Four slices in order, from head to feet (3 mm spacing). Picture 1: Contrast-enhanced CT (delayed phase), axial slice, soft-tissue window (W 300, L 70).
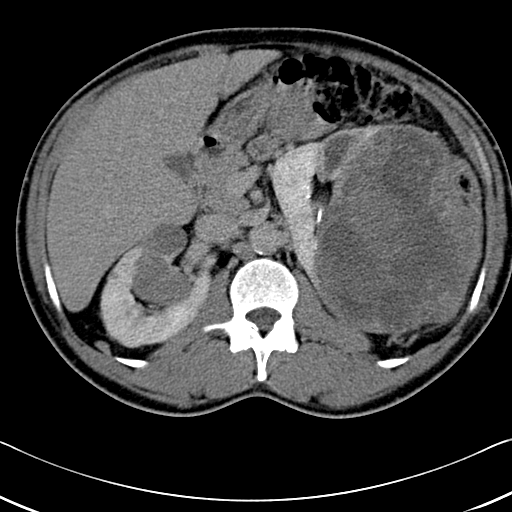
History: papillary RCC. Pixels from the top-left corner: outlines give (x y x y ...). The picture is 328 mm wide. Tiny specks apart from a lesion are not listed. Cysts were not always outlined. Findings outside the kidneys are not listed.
The picture shows the right kidney, outline (141 243 142 251 132 269 130 288 137 301 144 307 148 304 166 308 185 299 190 294 191 283 180 268 185 262 200 263 207 268 211 279 205 300 194 320 178 334 160 343 134 348 125 347 109 337 102 321 99 304 106 277 120 257). The picture shows the left kidney, outline (328 137 322 151 322 170 333 181 322 183 316 177 313 178 312 198 323 194 327 200 315 225 310 276 298 263 270 173 275 160 290 147 320 142). The picture shows a tumor in the left kidney, 141 mm in long axis; outline (386 123 409 124 438 133 458 160 459 185 465 199 478 209 482 230 479 261 468 279 463 299 450 320 440 324 421 324 416 329 398 334 373 333 339 321 325 306 311 278 316 225 330 196 334 181 323 170 324 146 330 136 339 131).
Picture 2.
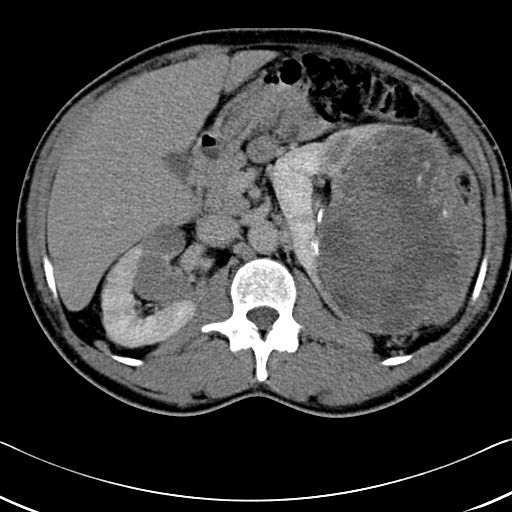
The picture shows the right kidney, outline (138 243 142 253 132 272 131 287 142 304 150 302 158 307 167 307 185 299 191 293 192 285 179 267 183 264 193 267 197 277 204 274 206 287 196 313 176 334 164 341 130 348 113 342 106 335 102 322 101 295 105 277 113 264). The left kidney is seen; outline (336 132 341 132 326 152 326 165 334 167 333 186 331 190 327 179 322 186 314 188 326 204 315 228 315 282 297 261 270 174 276 158 291 147 322 142). A tumor in the left kidney is seen (140 mm in long axis); outline (373 124 410 125 436 133 448 151 459 159 459 184 463 187 466 200 478 206 480 214 480 252 468 277 464 299 455 315 445 323 423 324 408 334 376 334 344 321 324 300 315 273 316 228 329 201 335 180 335 167 327 165 327 152 341 131).
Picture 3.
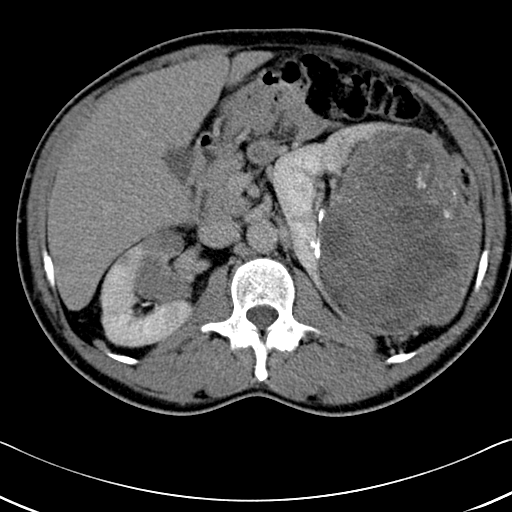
The right kidney (part 1 of 2) is seen; outline (141 242 143 253 132 278 132 288 145 300 168 304 183 299 191 288 189 299 193 309 187 322 164 340 141 347 125 347 111 342 105 335 101 291 105 275 112 264 126 250). The right kidney (part 2 of 2) is seen; outline (179 267 183 267 190 269 193 276 193 279 190 283 188 282 182 270 179 269). Left kidney: outline (354 126 345 136 350 141 338 168 337 183 333 191 331 192 327 176 322 177 323 201 326 205 315 233 319 253 315 261 320 283 318 285 296 258 270 174 275 160 282 154 305 144 322 142 334 133). Tumor in the left kidney: 140 mm in long axis; outline (388 123 411 126 433 133 441 140 448 152 458 156 460 160 461 183 464 186 467 198 478 207 481 233 477 259 468 279 463 301 451 320 444 324 437 326 436 324 427 324 408 335 375 335 344 320 325 299 316 265 316 260 320 253 316 239 317 228 323 218 330 195 338 183 339 168 351 141 346 136 355 126).
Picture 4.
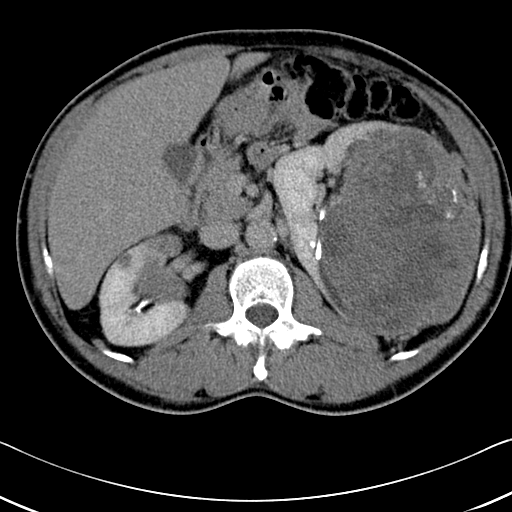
The right kidney (part 1 of 2) is seen; outline (143 241 148 253 136 274 135 284 138 293 162 302 175 301 186 294 183 300 190 310 185 321 162 340 136 347 126 347 110 343 104 334 101 323 99 291 104 276 111 263 116 260 122 267 130 266 132 257 130 254 125 252 126 250). The right kidney (part 2 of 2) is seen; outline (176 263 177 264 177 267 182 267 184 268 187 278 189 279 186 280 184 280 177 272 167 267 166 264). The left kidney is seen; outline (354 125 349 142 345 146 336 189 331 195 317 227 316 238 319 242 320 254 317 270 322 284 320 286 304 268 291 247 288 227 272 183 272 172 276 160 283 154 304 146 323 144 332 133). A tumor in the left kidney is seen (140 × 107 mm); outline (384 122 412 126 436 136 447 151 459 157 464 192 477 207 480 216 478 251 459 308 446 322 430 324 410 336 374 334 345 321 325 294 318 271 321 254 317 238 318 226 331 195 337 189 353 126 360 123).